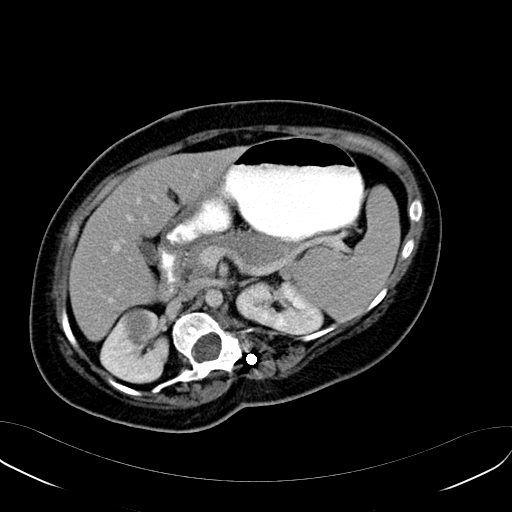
Picture 1: Axial slice of a venous-phase CT, soft-tissue window (W 400, L 90).
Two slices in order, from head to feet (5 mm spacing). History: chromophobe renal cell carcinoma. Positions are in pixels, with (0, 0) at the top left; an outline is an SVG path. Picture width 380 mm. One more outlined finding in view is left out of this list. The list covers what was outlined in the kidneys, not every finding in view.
[{"finding": "right kidney", "outline": "M147 310L157 316L159 335L168 345L167 359L158 378L148 382H129L113 375L102 366L100 352L121 317L128 338L145 337L153 325Z"}, {"finding": "right renal mass", "details": "25 × 24 mm", "outline": "M133 308H139L146 310L150 315L152 321V326L150 333L145 337L139 339H133L128 338L122 321V316L123 313Z"}, {"finding": "left kidney", "details": "66 mm in long axis", "outline": "M264 282L275 288L288 283L303 300L319 309L322 321L319 327L309 332L285 333L244 317L236 307V298L243 289Z"}]
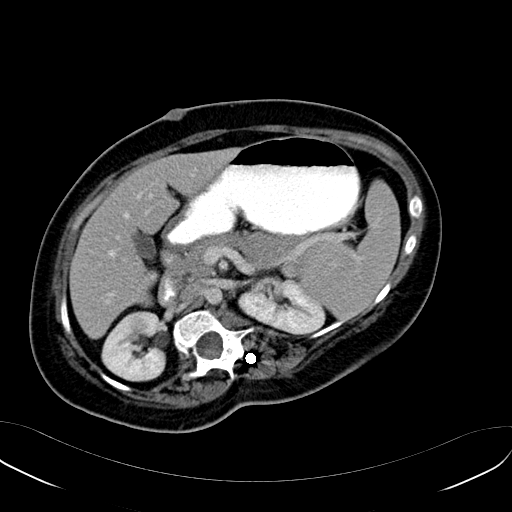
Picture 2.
[{"finding": "right kidney", "details": "54 × 48 mm", "outline": "M139 311L151 312L158 317L159 329L152 337L143 339L141 350L146 352L151 347L158 346L165 354L164 368L159 376L149 380L124 379L103 363L101 356L103 345L112 329L126 315Z"}, {"finding": "left kidney", "details": "66 mm in long axis", "outline": "M291 280L321 305L324 320L311 332L291 333L248 315L239 306L238 299L259 283L271 284Z"}]